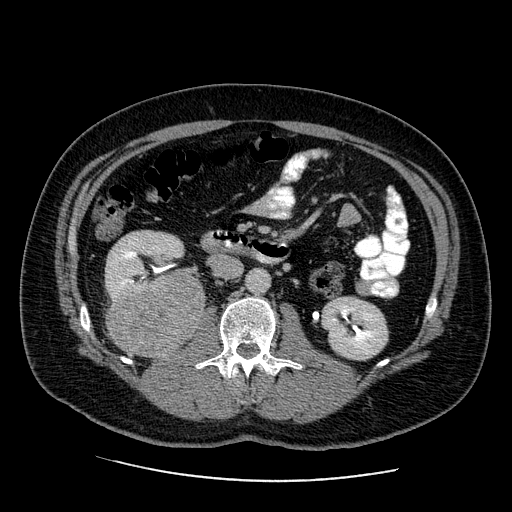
Axial slice of a contrast-enhanced CT (delayed phase), soft-tissue window (W 360, L 60).
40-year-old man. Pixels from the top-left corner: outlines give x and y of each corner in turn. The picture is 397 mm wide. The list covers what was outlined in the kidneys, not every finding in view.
- Right kidney: mean 125 HU; <outline>148 229 166 232 179 238 185 251 177 267 190 268 192 275 187 271 176 270 151 280 127 282 117 290 110 301 104 288 105 259 120 237 135 230</outline>
- Region outlined for the tumor in the right kidney: <outline>177 271 187 272 197 278 205 295 202 316 191 339 169 358 131 356 108 338 104 312 123 285 152 281</outline>
- Left kidney: 5.6 × 4.7 cm; <outline>351 296 368 302 382 312 388 338 379 353 366 360 353 360 332 350 328 331 321 323 322 310 332 300</outline>
Tissue diagnosis of the tumor in the right kidney: clear cell RCC.